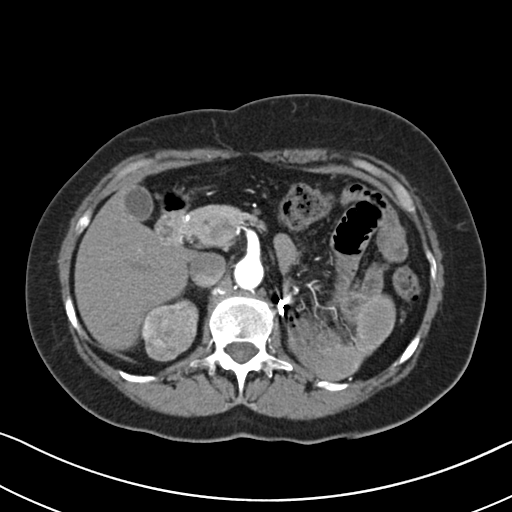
Axial slice of a contrast-enhanced CT (arterial phase), soft-tissue window (W 400, L 40).
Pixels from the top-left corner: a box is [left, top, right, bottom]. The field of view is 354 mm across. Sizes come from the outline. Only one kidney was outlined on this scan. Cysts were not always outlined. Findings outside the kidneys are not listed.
| Finding | Details | Position |
|---|---|---|
| Small part of the right kidney (part 1 of 2) | – | box [142, 321, 143, 327] |
| Small part of the right kidney (part 2 of 2) | – | box [144, 312, 149, 319] |